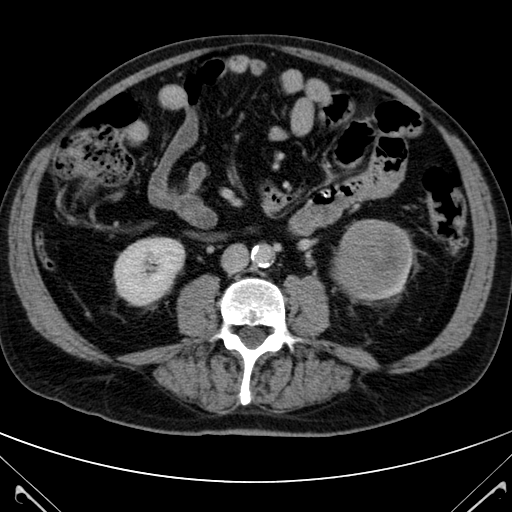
Picture 1: Axial slice of a contrast-enhanced CT (venous phase), soft-tissue window.
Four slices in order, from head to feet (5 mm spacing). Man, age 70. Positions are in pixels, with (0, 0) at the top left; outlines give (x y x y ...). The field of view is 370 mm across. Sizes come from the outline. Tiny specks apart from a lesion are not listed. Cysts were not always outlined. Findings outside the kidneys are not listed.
The right kidney is seen (60 mm in long axis); outline (150 237 166 237 180 241 185 250 184 265 168 294 145 306 130 305 116 295 113 269 119 252 132 243). The picture shows a tumor in the left kidney, 64 × 59 mm; outline (366 219 390 222 405 230 413 249 411 265 402 287 387 297 373 300 352 299 331 274 334 251 347 228 355 221). Left kidney: outline (409 270 403 291 394 296 385 298 402 287).
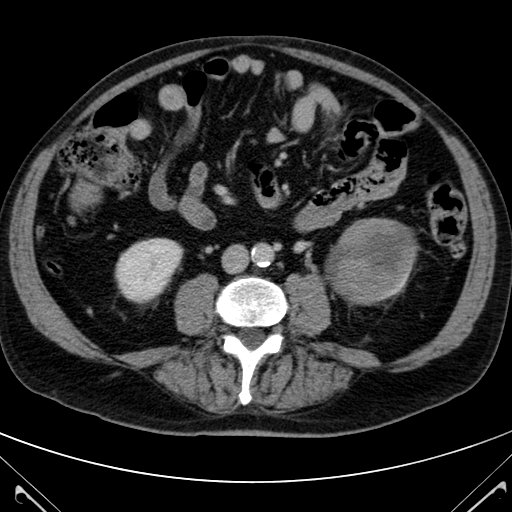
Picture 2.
The right kidney is seen (57 mm in long axis); outline (151 238 166 238 180 244 183 250 180 266 157 298 146 303 137 303 120 294 114 272 120 253 136 242). The picture shows a tumor in the left kidney, 73 mm in long axis; outline (385 218 412 228 418 249 401 292 373 304 352 304 334 292 325 278 326 259 331 246 354 221).
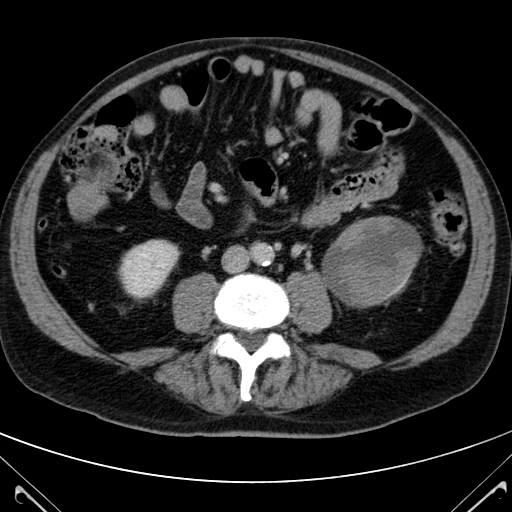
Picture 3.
The picture shows the right kidney, 51 mm in long axis; outline (152 239 173 243 180 254 160 290 152 297 139 300 128 296 123 290 117 273 121 255 133 246). Tumor in the left kidney: 77 × 61 mm; outline (389 216 414 226 422 249 400 293 380 304 360 308 341 301 326 285 322 275 324 256 348 225 360 219).
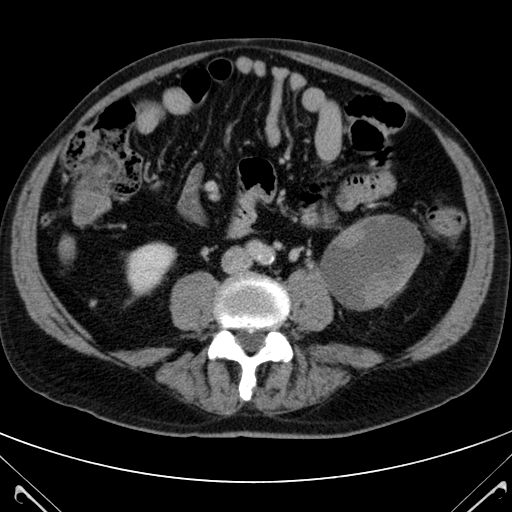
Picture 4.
The picture shows the right kidney, 45 mm in long axis; outline (150 242 162 242 174 247 176 256 161 282 148 294 135 296 126 278 127 254). The picture shows a tumor in the left kidney, 80 × 62 mm; outline (395 215 415 224 423 244 422 252 400 293 383 304 361 310 345 306 330 294 319 268 326 249 340 230 368 216).
Pathology of the tumor in the left kidney: papillary RCC.